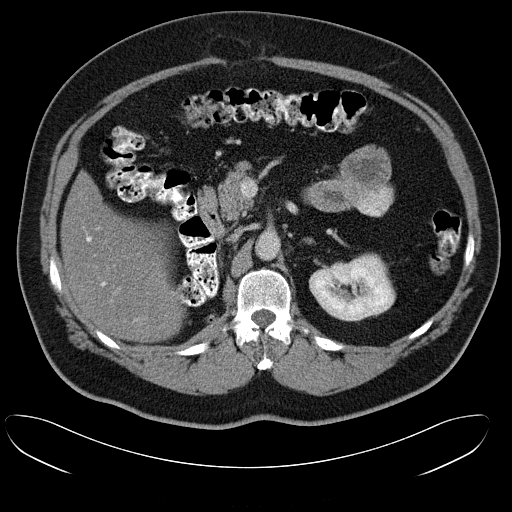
Picture 1: Axial slice of a venous-phase CT, soft-tissue window (W 400, L 50).
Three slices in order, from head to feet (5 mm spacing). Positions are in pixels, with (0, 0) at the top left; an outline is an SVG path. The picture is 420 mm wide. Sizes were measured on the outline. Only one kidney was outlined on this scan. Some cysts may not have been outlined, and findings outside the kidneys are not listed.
[{"finding": "left kidney", "details": "73 × 59 mm", "outline": "M363 253L378 254L387 265L395 299L389 309L356 321L342 320L327 314L310 291V275L336 262H349Z"}]
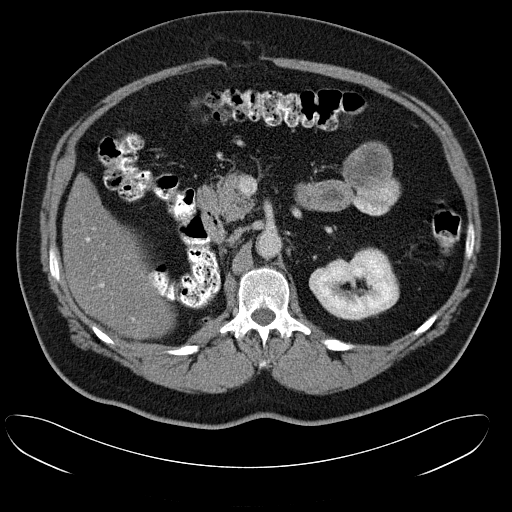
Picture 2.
[{"finding": "left kidney", "details": "76 × 61 mm, averaging 145 HU", "outline": "M373 248L387 256L398 283L399 295L396 303L378 314L358 320L337 317L327 312L309 287L311 273L336 259L348 261L356 252Z"}]
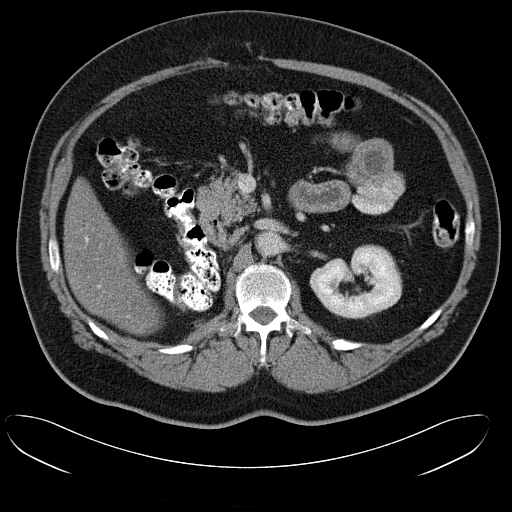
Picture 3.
[{"finding": "left kidney", "details": "76 × 62 mm, averaging 150 HU", "outline": "M362 245H377L389 251L399 271L401 292L397 303L360 318L335 314L319 301L310 285L311 274L315 269L336 258L349 264L353 252Z"}]